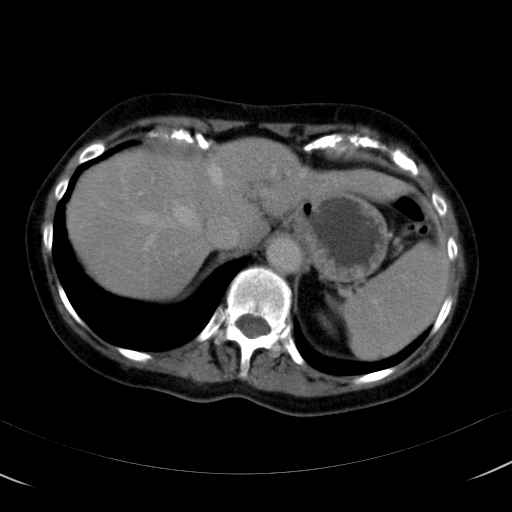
Picture 1: Axial slice of a venous-phase CT, soft-tissue window.
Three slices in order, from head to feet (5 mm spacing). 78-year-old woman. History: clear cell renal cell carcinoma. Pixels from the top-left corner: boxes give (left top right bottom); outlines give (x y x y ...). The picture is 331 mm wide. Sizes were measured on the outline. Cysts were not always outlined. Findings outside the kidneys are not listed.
The left kidney is seen (10 mm in long axis); box (320 317 331 328).
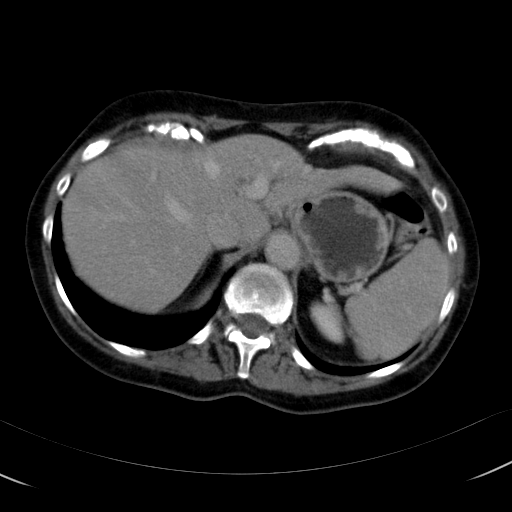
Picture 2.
The right kidney is seen; outline (208 288 210 288 211 290 209 297 204 303 198 305 198 296 201 295 204 289). Left kidney: 33 mm in long axis; outline (315 300 332 303 338 306 342 315 343 330 345 331 345 339 343 342 336 343 325 339 314 326 310 316 310 307).
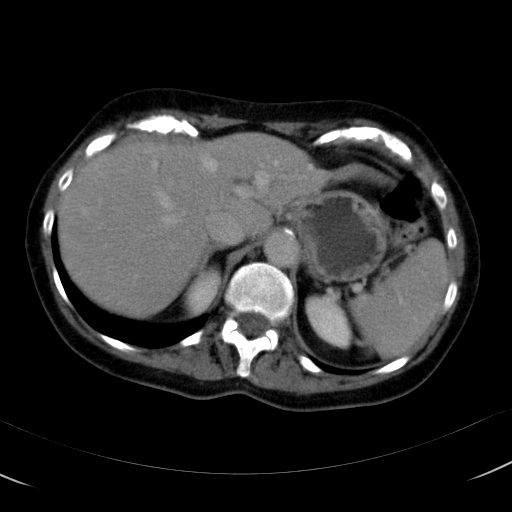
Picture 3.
Right kidney: 35 × 19 mm; outline (210 267 216 268 221 276 221 282 215 298 208 309 191 316 184 308 184 293 199 271). The left kidney is seen (42 × 24 mm); outline (324 293 338 298 347 315 352 331 352 339 347 348 329 345 318 338 305 312 306 297).